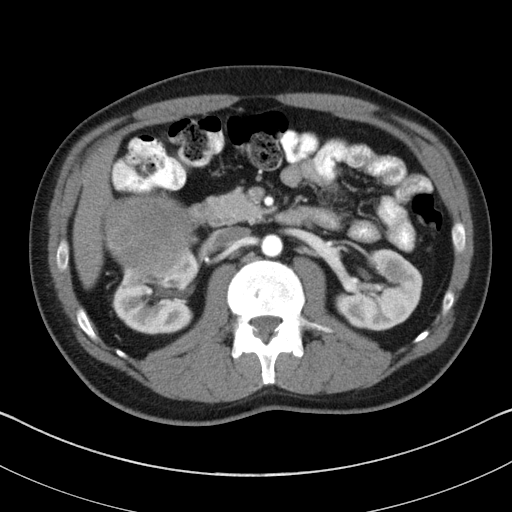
Picture 1: Contrast-enhanced CT (arterial phase), axial slice, soft-tissue window (W 400, L 50).
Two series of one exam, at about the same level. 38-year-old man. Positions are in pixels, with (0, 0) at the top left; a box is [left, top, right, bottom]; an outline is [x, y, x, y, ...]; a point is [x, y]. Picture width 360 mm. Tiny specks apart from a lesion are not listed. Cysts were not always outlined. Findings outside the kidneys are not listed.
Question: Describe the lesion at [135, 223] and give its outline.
Answer: Right renal mass, 68 mm in long axis, averaging 60 HU; outline [162, 192, 186, 208, 194, 226, 196, 241, 171, 271, 161, 276, 141, 275, 123, 268, 107, 250, 104, 215, 116, 199].
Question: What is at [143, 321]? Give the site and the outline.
Answer: Right kidney, 70 × 58 mm; outline [191, 250, 198, 270, 192, 282, 192, 291, 187, 296, 192, 315, 188, 325, 171, 333, 148, 334, 132, 330, 116, 316, 112, 305, 113, 296, 122, 281, 124, 269, 142, 276, 161, 277, 172, 271].
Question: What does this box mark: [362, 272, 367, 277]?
Answer: Left kidney (part 1 of 2), 5 × 2 mm.
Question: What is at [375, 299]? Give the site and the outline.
Answer: Left kidney (part 2 of 2), 64 × 53 mm; outline [388, 250, 410, 261, 420, 274, 418, 302, 410, 316, 387, 329, 372, 330, 355, 326, 339, 314, 336, 306, 337, 295, 345, 291, 344, 288, 353, 277, 378, 288, 390, 285, 368, 260, 374, 251].
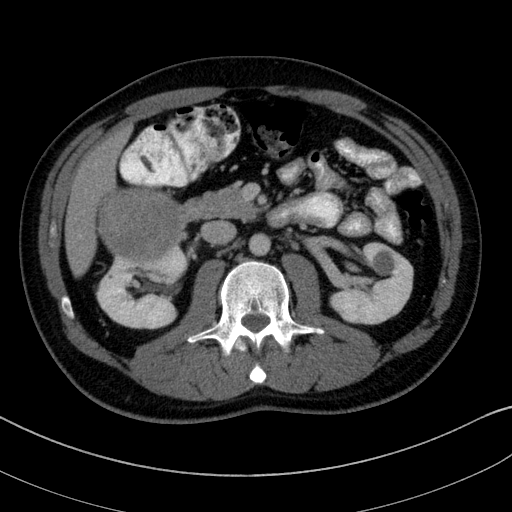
Picture 2: Contrast-enhanced CT (venous phase), axial slice, soft-tissue window (W 450, L 110), mean of 3 thin slices.
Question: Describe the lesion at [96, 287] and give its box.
Answer: Edge of the right renal cyst, 4 mm in long axis; box [94, 285, 98, 290].
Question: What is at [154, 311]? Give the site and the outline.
Answer: Right kidney, 73 × 62 mm; outline [179, 242, 187, 260, 187, 267, 178, 280, 179, 288, 173, 295, 172, 301, 177, 314, 172, 323, 153, 330, 132, 329, 113, 321, 104, 313, 98, 304, 95, 292, 99, 288, 100, 279, 110, 266, 114, 255, 134, 263, 143, 263, 161, 258].
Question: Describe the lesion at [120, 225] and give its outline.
Answer: Right renal mass, 64 × 54 mm, about 85 HU; outline [119, 189, 164, 192, 180, 207, 185, 223, 183, 230, 185, 237, 158, 259, 135, 262, 115, 255, 99, 234, 99, 211, 103, 199].
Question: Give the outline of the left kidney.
Answer: Outline [367, 243, 385, 244, 409, 261, 412, 266, 413, 281, 409, 298, 397, 315, 382, 322, 366, 324, 344, 320, 331, 306, 330, 296, 338, 290, 338, 282, 344, 274, 361, 278, 364, 286, 371, 287, 376, 280, 390, 274, 395, 268, 395, 261, 390, 252, 381, 250, 373, 255, 373, 269, 368, 266, 362, 254, 363, 247], about 165 HU.
The right renal mass measures 60 HU on picture 1 (arterial phase) and 85 HU on picture 2 (venous phase).
Pathology of the right renal mass: chromophobe RCC.